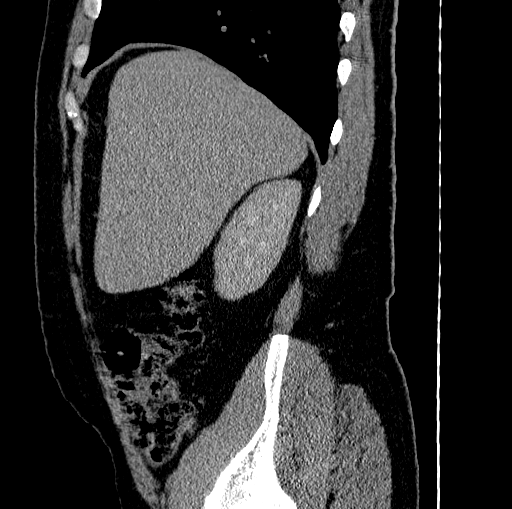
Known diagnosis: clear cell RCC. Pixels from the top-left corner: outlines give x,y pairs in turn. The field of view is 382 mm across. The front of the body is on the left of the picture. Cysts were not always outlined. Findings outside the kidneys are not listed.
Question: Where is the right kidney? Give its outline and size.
Answer: Outline (284,179,296,180,301,185,301,195,285,246,275,267,261,287,233,300,222,297,214,283,214,251,223,229,240,204,260,185), 104 × 47 mm, mean 90 HU.
Contrast-enhanced CT (delayed phase), sagittal reformat, soft-tissue window (W 300, L 70).